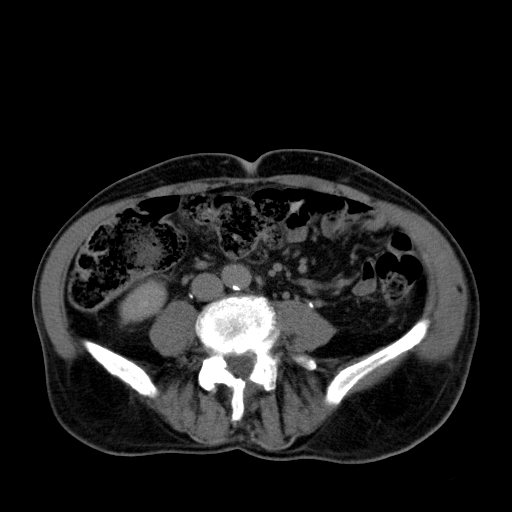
Picture 1: Delayed-phase CT, axial slice, soft-tissue window (W 400, L 90).
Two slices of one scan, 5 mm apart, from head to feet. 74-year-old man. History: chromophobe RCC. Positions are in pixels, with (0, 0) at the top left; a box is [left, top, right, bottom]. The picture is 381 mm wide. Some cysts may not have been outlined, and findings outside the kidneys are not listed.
The picture shows the right kidney, 4.4 × 2.6 cm, averaging 80 HU; box [118, 278, 167, 325].
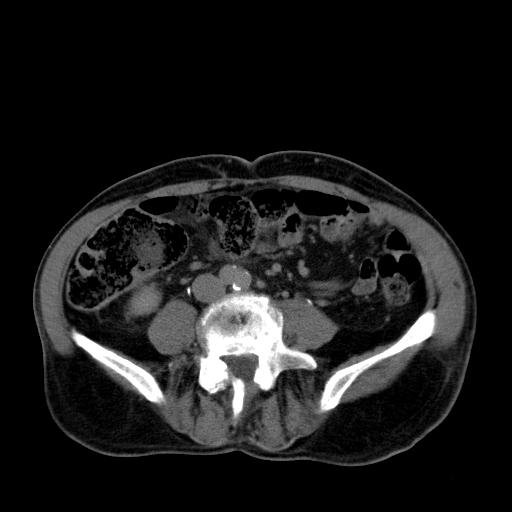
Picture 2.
The picture shows the right kidney, 3.1 × 1.9 cm, averaging 60 HU; box [126, 284, 161, 316].